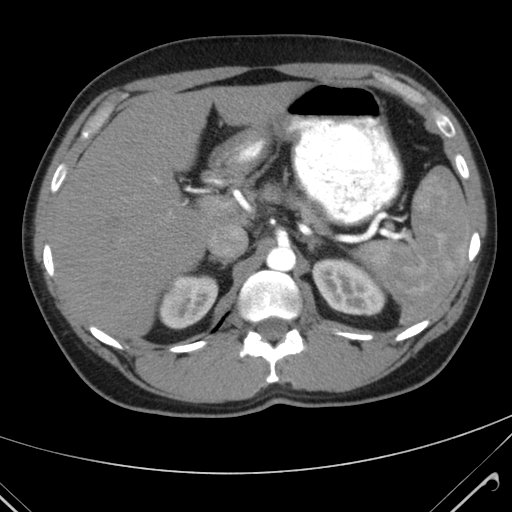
Picture 1: Axial slice of a contrast-enhanced CT (arterial phase), soft-tissue window (W 400, L 40), mean of 3 thin slices.
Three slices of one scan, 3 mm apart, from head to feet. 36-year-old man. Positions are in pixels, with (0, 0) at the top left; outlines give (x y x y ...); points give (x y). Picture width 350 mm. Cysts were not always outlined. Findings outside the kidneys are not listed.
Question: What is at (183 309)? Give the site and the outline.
Answer: Right kidney, 46 × 33 mm, mean 100 HU; outline (183 275 205 275 214 279 217 294 204 316 182 328 171 328 162 323 159 307 163 294 173 279).
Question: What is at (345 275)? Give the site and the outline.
Answer: Left kidney, 55 × 33 mm, mean 105 HU; outline (336 259 356 265 380 287 384 301 380 312 369 315 350 314 332 308 315 283 314 265 321 260).
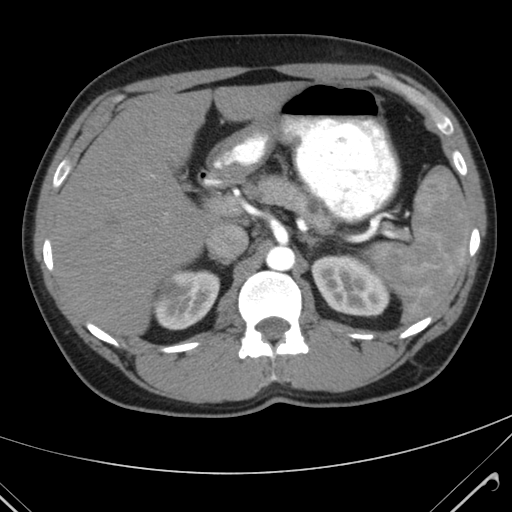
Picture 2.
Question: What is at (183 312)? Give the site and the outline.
Answer: Right kidney, 52 × 36 mm, averaging 95 HU; outline (182 271 208 271 216 274 219 285 215 301 198 322 181 329 169 329 158 323 154 306 159 292 170 299 180 294 181 288 177 283 166 280 170 275).
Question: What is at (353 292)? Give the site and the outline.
Answer: Left kidney, 58 × 38 mm, mean 100 HU; outline (330 256 348 256 364 263 379 276 386 288 388 300 383 312 367 316 347 314 332 308 315 283 312 271 314 262).
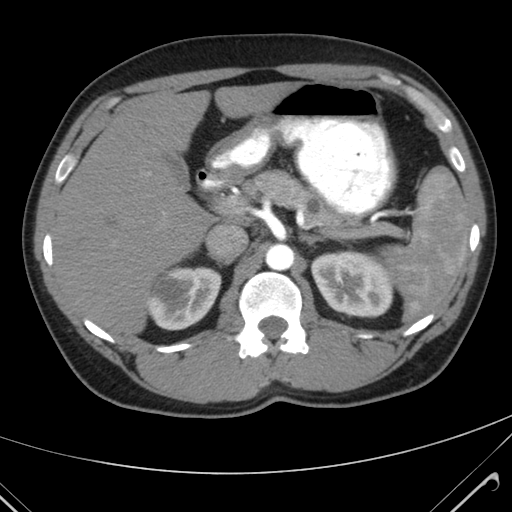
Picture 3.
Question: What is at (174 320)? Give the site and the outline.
Answer: Right kidney, 56 × 40 mm, mean 95 HU; outline (203 267 214 270 221 276 214 303 198 322 172 330 160 327 151 318 148 299 156 284 156 293 163 303 176 303 182 294 181 284 177 279 161 278 169 270).
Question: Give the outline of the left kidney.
Answer: Outline (345 251 362 253 381 265 391 285 392 299 390 305 382 314 375 316 350 315 336 311 327 304 315 282 312 272 314 260 323 254), 61 × 43 mm.